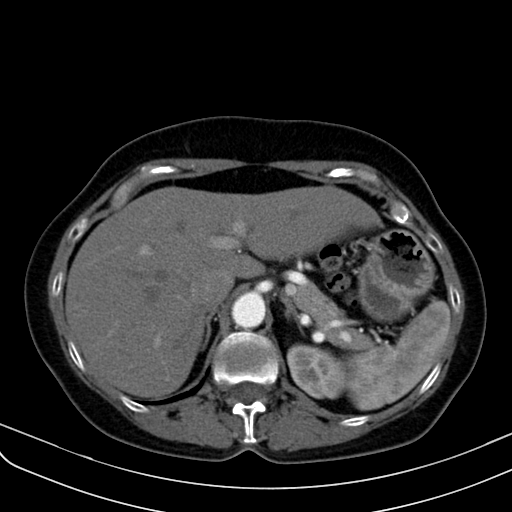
Picture 1: Axial slice of an arterial-phase CT, soft-tissue window (W 450, L 110).
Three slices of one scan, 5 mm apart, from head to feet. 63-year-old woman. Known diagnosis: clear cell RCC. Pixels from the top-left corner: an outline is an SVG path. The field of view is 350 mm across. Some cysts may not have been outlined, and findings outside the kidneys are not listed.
FINDINGS: The left kidney is seen (4.8 × 3.2 cm, mean 115 HU); outline M300 343L328 350L339 360L345 373V386L342 393L332 398H318L305 392L294 383L286 357L288 349Z.
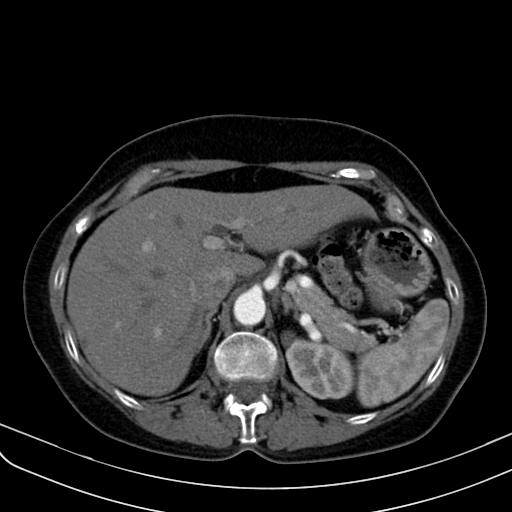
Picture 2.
FINDINGS:
1. Cyst in the upper pole of the left kidney: 1.3 × 1.1 cm, mean 30 HU; outline M290 330L294 332L296 338L291 347L285 348L281 341V335L282 331Z.
2. Left kidney: 5.3 × 3.8 cm, about 115 HU; outline M298 338L334 344L346 352L352 365V391L338 398H319L306 393L294 380L286 360V349Z.
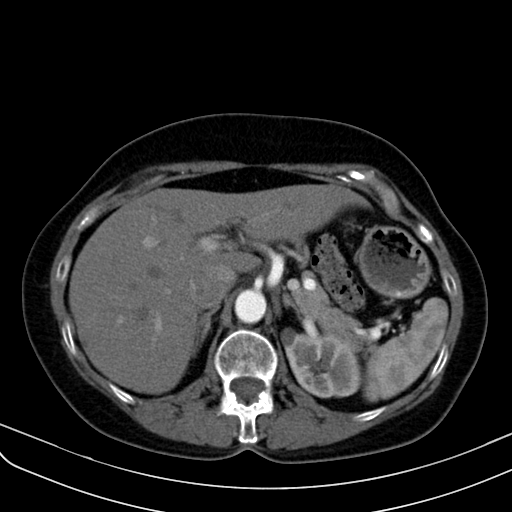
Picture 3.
FINDINGS:
1. A cyst in the upper pole of the left kidney is seen (1.4 × 1.1 cm); outline M285 328H291L296 334L292 346L285 347L281 340V334Z.
2. The picture shows the left kidney, 5.8 × 4.2 cm, about 100 HU; outline M297 333H328L348 343L356 352L360 364L361 378L358 390L346 396L328 397L307 392L296 380L285 348L292 346Z.